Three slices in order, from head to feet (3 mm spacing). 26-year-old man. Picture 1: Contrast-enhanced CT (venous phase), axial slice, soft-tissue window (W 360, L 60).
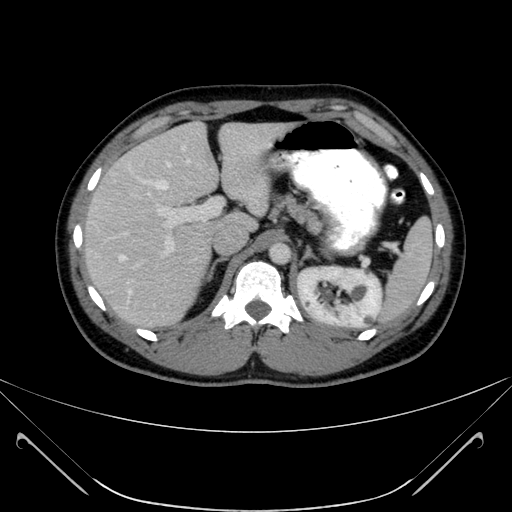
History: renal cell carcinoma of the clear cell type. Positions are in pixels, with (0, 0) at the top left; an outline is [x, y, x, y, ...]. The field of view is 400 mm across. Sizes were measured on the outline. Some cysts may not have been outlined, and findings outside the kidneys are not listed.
Left kidney: 7.1 × 5.1 cm; outline [336, 265, 364, 269, 366, 274, 372, 272, 378, 278, 382, 291, 381, 307, 375, 321, 367, 315, 362, 321, 369, 326, 357, 328, 332, 325, 309, 318, 301, 306, 297, 278, 301, 269, 310, 266].
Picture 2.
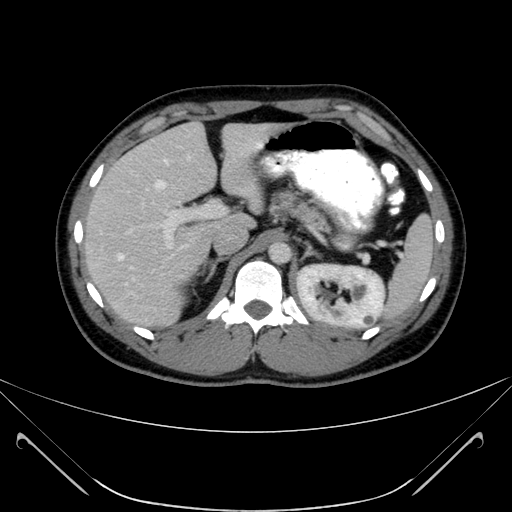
The picture shows the left kidney, 7.3 × 5.2 cm; outline [315, 263, 333, 263, 372, 270, 382, 279, 385, 289, 380, 317, 372, 326, 363, 328, 313, 320, 303, 309, 298, 295, 297, 276, 301, 267].
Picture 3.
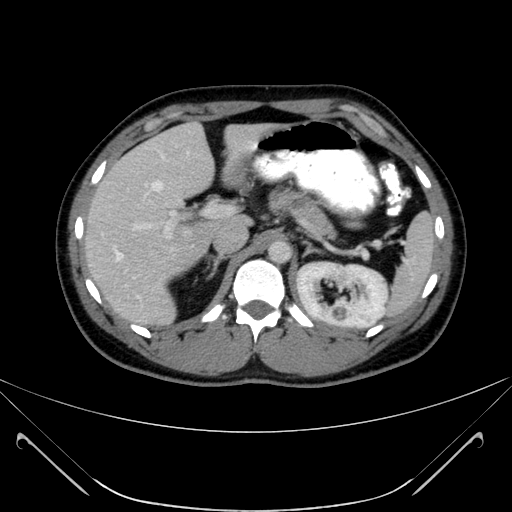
The left kidney is seen (7.6 × 5.3 cm); outline [315, 261, 329, 261, 344, 265, 358, 264, 378, 272, 384, 277, 388, 289, 384, 315, 364, 328, 341, 326, 312, 319, 302, 308, 298, 294, 297, 275, 301, 266].